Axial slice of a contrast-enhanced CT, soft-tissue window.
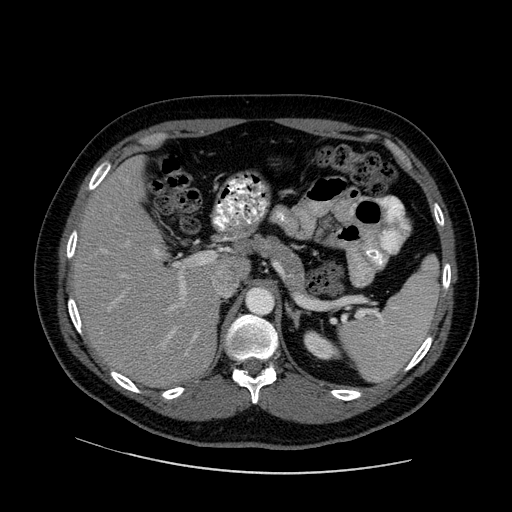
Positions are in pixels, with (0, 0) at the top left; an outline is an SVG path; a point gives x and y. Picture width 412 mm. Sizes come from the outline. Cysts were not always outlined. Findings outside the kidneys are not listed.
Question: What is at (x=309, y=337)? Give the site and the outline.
Answer: Left kidney, 32 mm in long axis; outline M309 331H313L331 341L338 350L339 354L338 356L334 358L324 359L314 355L309 351L304 343L305 333Z.